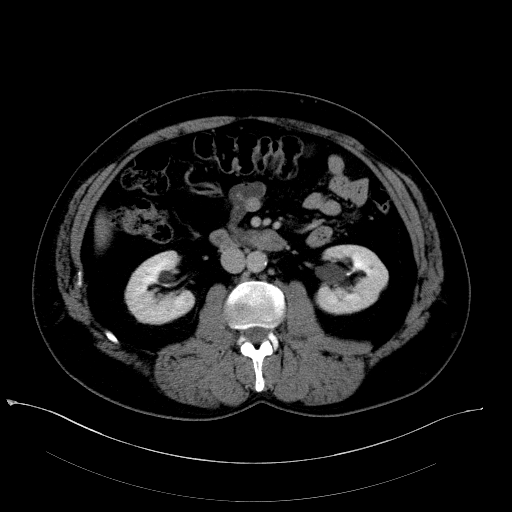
Picture 1: Axial slice of a contrast-enhanced CT, soft-tissue window (W 300, L 70).
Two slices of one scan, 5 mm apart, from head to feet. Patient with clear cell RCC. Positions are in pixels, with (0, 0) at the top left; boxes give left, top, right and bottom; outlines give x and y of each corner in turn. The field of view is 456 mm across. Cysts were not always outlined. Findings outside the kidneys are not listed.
| Finding | Details | Position |
|---|---|---|
| Right kidney | 72 mm in long axis | <outline>174 250 181 257 174 280 185 277 170 287 156 285 162 293 183 286 194 295 194 305 183 316 169 322 139 322 128 311 124 299 131 273 154 254</outline> |
| Left kidney | 71 mm in long axis | <outline>340 244 354 244 370 249 381 260 388 273 386 286 370 306 350 313 334 314 320 309 315 303 314 297 322 281 318 275 320 268 327 263 322 258 323 250</outline> |
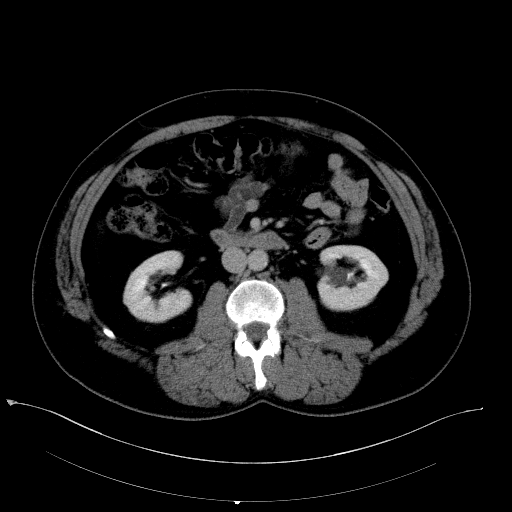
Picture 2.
| Finding | Details | Position |
|---|---|---|
| Right kidney (part 1 of 2) | 72 × 61 mm | <outline>172 249 180 251 183 256 181 266 175 274 164 274 158 280 152 295 158 297 167 291 183 287 192 296 191 306 183 313 163 322 146 322 137 319 123 302 123 292 129 275 138 264 154 254</outline> |
| Right kidney (part 2 of 2) | – | <box>160 281 172 289</box> |
| Left kidney | 67 × 62 mm | <outline>340 244 358 245 369 248 386 267 388 279 373 301 350 311 334 311 323 306 317 285 319 272 323 268 319 254 324 248</outline> |